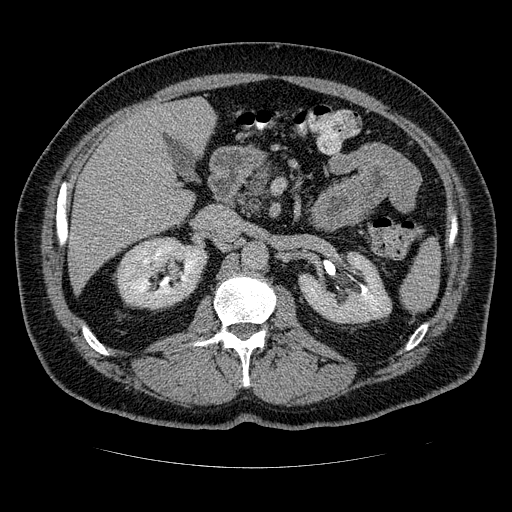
Picture 1: Axial slice of a delayed-phase CT, soft-tissue window (W 350, L 50).
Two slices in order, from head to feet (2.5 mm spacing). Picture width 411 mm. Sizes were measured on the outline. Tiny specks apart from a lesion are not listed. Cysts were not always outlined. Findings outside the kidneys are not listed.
FINDINGS:
1. The right kidney is seen (7.8 × 5.8 cm, averaging 115 HU).
2. The picture shows the outer part of the right renal mass, 0.8 × 0.5 cm.
3. The picture shows the left kidney, 8.0 × 5.9 cm.
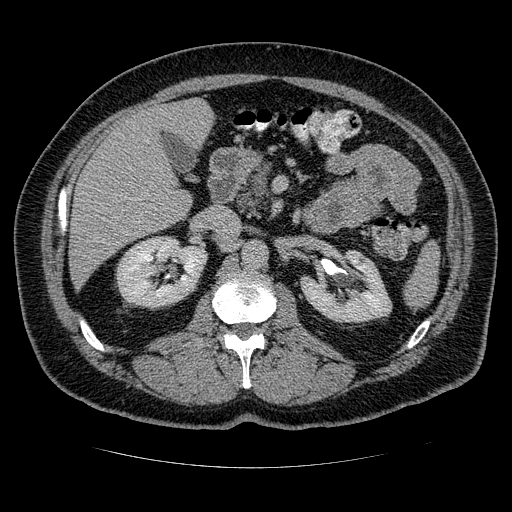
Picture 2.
FINDINGS:
1. Right kidney: 7.8 × 5.8 cm.
2. The picture shows the left kidney, 7.8 × 6.0 cm.
3. Edge of the cyst in the middle part of the left kidney: 0.5 × 0.5 cm.